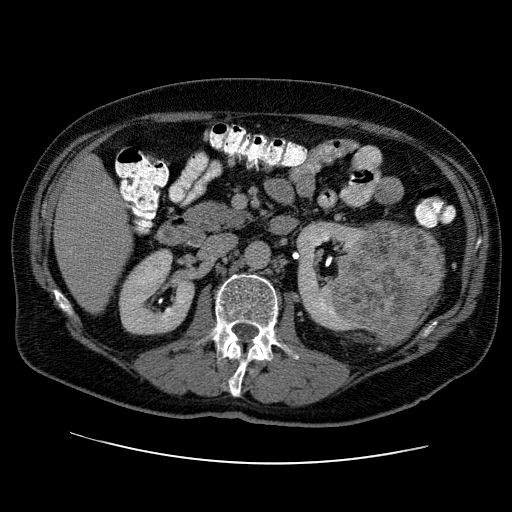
TECHNIQUE: Contrast-enhanced CT (delayed phase), axial slice, soft-tissue window (W 450, L 110).
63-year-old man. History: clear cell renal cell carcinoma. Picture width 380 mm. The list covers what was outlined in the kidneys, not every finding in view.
FINDINGS:
1. The right kidney is seen (67 × 53 mm, mean 145 HU).
2. The left kidney is seen (averaging 150 HU).
3. Mass in the left kidney: 94 × 84 mm, averaging 90 HU.